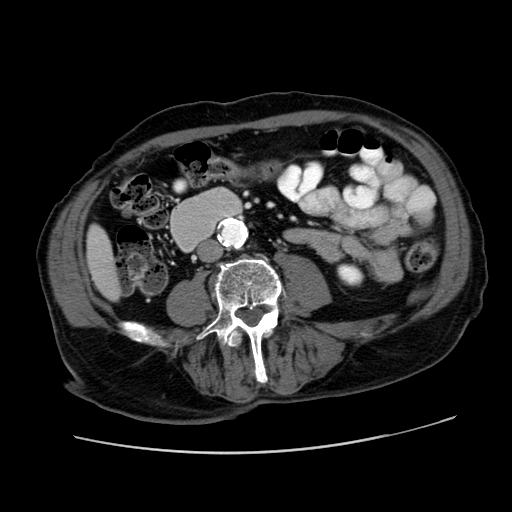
TECHNIQUE: Axial slice of a contrast-enhanced CT, soft-tissue window.
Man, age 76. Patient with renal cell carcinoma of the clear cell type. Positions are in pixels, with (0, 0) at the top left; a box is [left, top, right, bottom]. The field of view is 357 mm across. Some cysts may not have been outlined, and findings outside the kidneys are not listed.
FINDINGS: The left kidney is seen; box [351, 272, 360, 283].